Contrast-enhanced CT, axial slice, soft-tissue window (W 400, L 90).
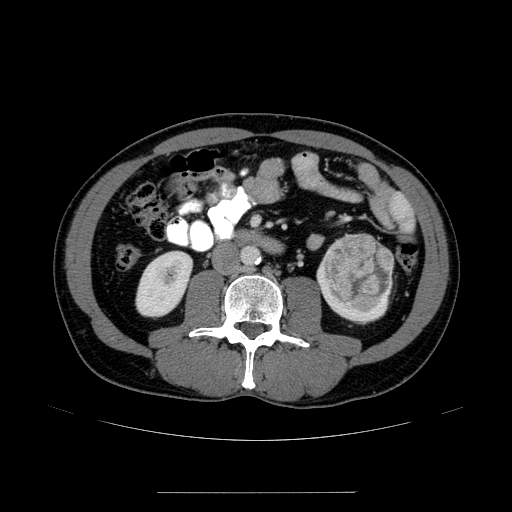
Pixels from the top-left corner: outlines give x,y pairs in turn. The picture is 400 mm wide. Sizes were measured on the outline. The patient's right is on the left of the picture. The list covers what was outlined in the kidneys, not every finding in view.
[{"finding": "right kidney", "details": "61 mm in long axis, about 190 HU", "outline": "(179,251,188,253,192,259,192,269,178,305,159,317,140,315,135,307,135,296,140,277,147,265,165,252)"}, {"finding": "left kidney", "details": "averaging 190 HU", "outline": "(324,255,324,273,331,287,349,306,367,312,376,306,382,296,390,292,388,307,381,318,369,323,356,323,341,317,329,308,316,276)"}, {"finding": "mass in the left kidney", "details": "63 × 56 mm, mean 120 HU", "outline": "(345,234,370,234,394,256,391,290,367,311,355,309,340,299,325,273,325,252,335,239)"}]
Tissue diagnosis of the mass in the left kidney: clear cell RCC.